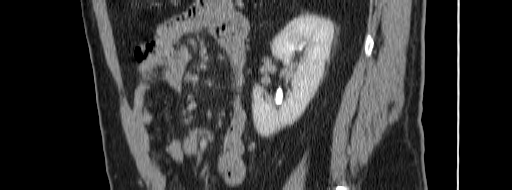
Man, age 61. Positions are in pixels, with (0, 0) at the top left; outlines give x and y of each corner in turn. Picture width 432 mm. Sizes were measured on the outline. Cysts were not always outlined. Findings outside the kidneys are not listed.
The left kidney is seen (115 × 53 mm); <outline>305 12 329 18 334 24 335 34 330 58 324 65 323 79 315 94 293 123 270 136 260 135 252 120 252 90 262 76 265 60 271 58 270 42 285 24</outline>.
Sagittal reformat of a contrast-enhanced CT (delayed phase), soft-tissue window (W 400, L 50).